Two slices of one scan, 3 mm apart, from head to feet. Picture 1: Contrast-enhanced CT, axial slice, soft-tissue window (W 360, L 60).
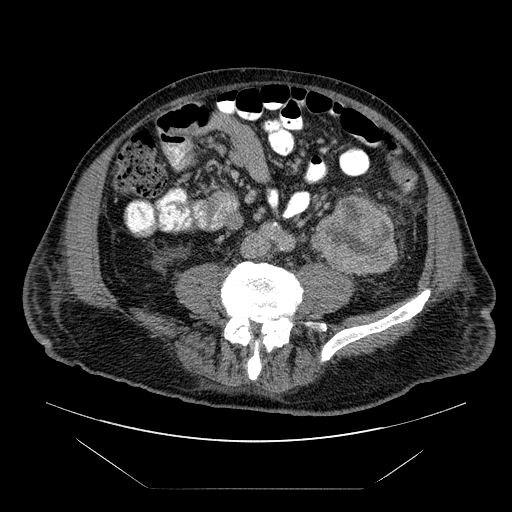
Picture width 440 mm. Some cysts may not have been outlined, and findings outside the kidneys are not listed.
The picture shows a left renal cyst, 7.6 × 7.1 cm.
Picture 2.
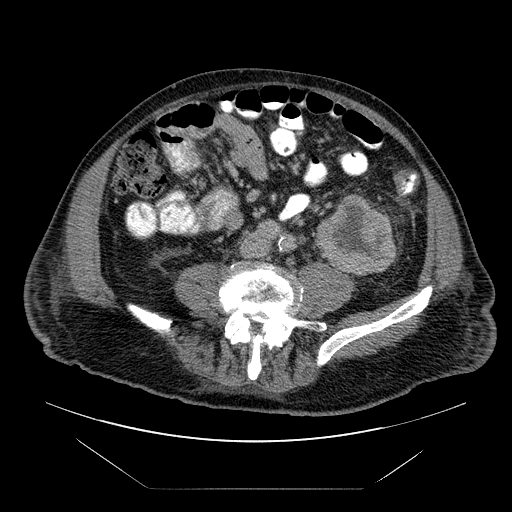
Left renal cyst: 7.3 cm in long axis.